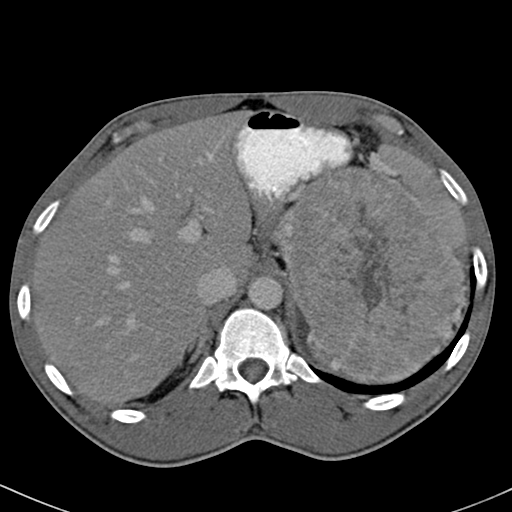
Picture 1: Contrast-enhanced CT, axial slice, soft-tissue window (W 450, L 110).
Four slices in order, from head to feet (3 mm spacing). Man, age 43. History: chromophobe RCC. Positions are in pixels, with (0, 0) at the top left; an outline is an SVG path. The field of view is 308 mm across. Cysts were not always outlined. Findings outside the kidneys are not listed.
The region outlined for the mass in the left kidney is seen; outline M367 168L400 182L415 198L430 230L437 239L453 249L457 256L466 263L468 298L465 307L456 315L451 339L422 367L394 382H355L344 378L325 362L309 344V325L300 312L290 287L289 272L282 251L285 213L296 201L300 191L307 184L336 169Z.
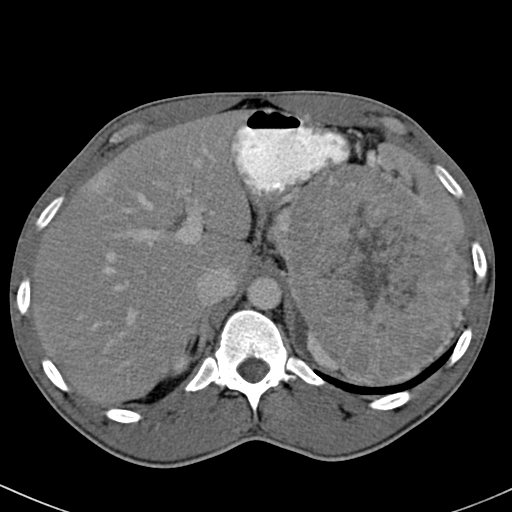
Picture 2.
The picture shows the right kidney, 19 × 10 mm, about 120 HU; outline M185 350L190 356V363L187 369L177 375H167L168 370L173 361L182 351Z. The region outlined for the mass in the left kidney is seen; outline M344 164L374 167L405 183L419 197L436 231L446 241L454 244L468 263L470 273L469 301L454 328L453 337L438 357L417 374L402 382L383 385L351 383L338 370L324 364L313 353L308 344L306 324L290 292L287 264L277 246L280 238L278 225L282 214L296 197L300 189L319 174Z.
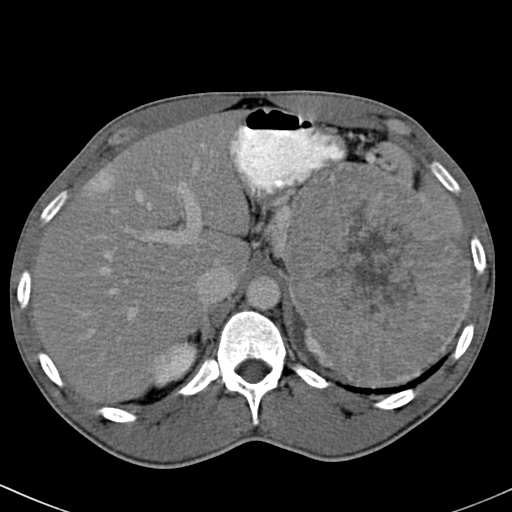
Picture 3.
Right kidney: 35 × 20 mm, about 170 HU; outline M183 341H190L196 344L197 356L195 363L183 378L162 387H156L153 385L154 358L156 356L165 352L172 345Z. Region outlined for the mass in the left kidney: outline M344 162L374 164L394 176L407 179L415 191L423 196L428 211L447 236L458 245L468 260L471 271L468 308L444 354L417 377L386 387H361L346 382L343 375L327 367L309 349L305 339V324L290 297L287 269L274 246V229L299 188L315 174L328 171Z.
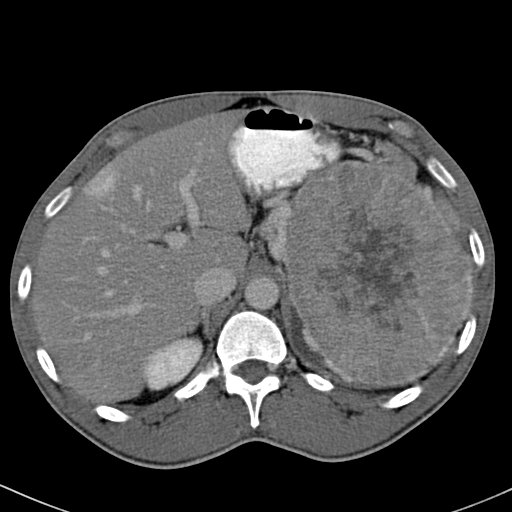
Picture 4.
Right kidney: 44 mm in long axis, about 195 HU; outline M184 336H195L201 339V357L186 378L160 390L147 389L142 367L148 353Z. The picture shows the region outlined for the mass in the left kidney, outline M339 162H379L400 169L413 179L416 185L427 193L435 211L463 249L473 270L469 308L456 330L453 342L439 363L412 382L392 387L365 388L346 382L327 368L321 356L309 348L304 338L302 320L295 312L289 296L285 265L274 251L275 227L294 193L314 173Z.